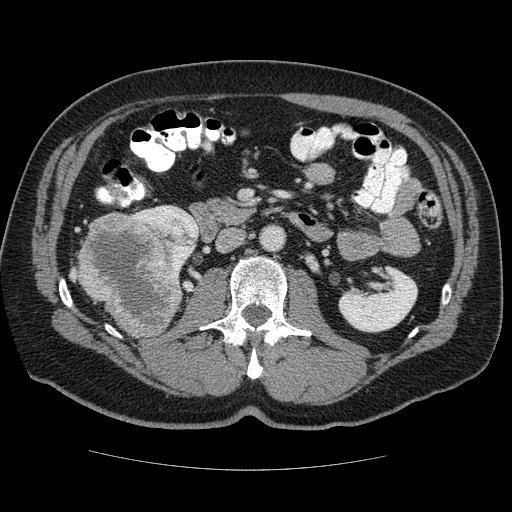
Contrast-enhanced CT (venous phase), axial slice, soft-tissue window (W 400, L 50).
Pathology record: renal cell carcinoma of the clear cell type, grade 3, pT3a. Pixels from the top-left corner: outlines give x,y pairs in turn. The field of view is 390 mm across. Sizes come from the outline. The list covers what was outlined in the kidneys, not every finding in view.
A tumor in the right kidney is seen (101 mm in long axis, mean 75 HU); outline (113,212,134,215,159,234,178,273,182,294,178,309,159,335,139,338,128,336,106,311,103,302,94,301,78,282,78,252,89,225,97,218). Right kidney: mean 150 HU; outline (170,205,184,210,193,219,198,229,196,245,179,273,170,260,157,230,133,214,145,209). The picture shows the left kidney, 62 × 43 mm, mean 165 HU; outline (388,266,415,281,417,292,413,306,402,321,389,329,378,332,361,331,353,328,340,311,339,300,346,291,354,288,366,292,385,290,382,287,389,282,385,269).